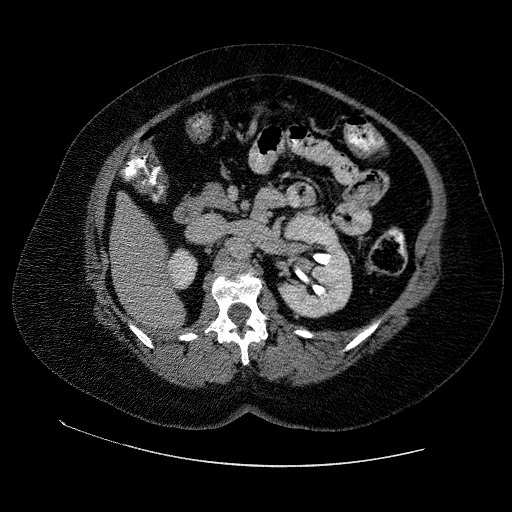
Picture 1: Contrast-enhanced CT (delayed phase), axial slice, soft-tissue window.
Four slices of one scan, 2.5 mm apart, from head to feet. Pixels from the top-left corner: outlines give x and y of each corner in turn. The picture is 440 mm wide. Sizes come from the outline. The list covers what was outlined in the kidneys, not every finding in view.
FINDINGS:
1. The picture shows the right kidney, 36 × 26 mm; <outline>179 248 189 251 197 263 195 277 187 288 182 289 175 288 169 277 167 266 168 259</outline>.
2. Left kidney: 92 mm in long axis; <outline>299 213 318 216 331 224 346 252 352 276 352 290 346 305 318 318 300 316 292 311 278 290 278 283 286 278 283 272 289 243 285 239 284 228 289 219</outline>.
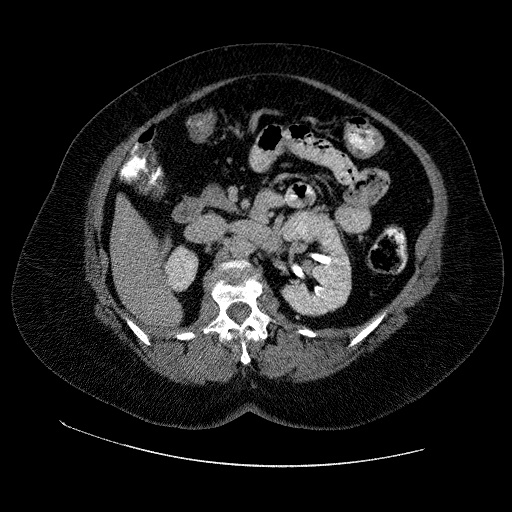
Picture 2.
FINDINGS:
1. The picture shows the right kidney (part 1 of 2), 13 × 6 mm; <outline>167 236 170 239 171 245 168 250 165 244 165 238</outline>.
2. Right kidney (part 2 of 2): 40 × 28 mm; <outline>180 245 194 251 198 262 195 277 188 288 176 291 167 283 164 265 170 252</outline>.
3. The picture shows the left kidney, 93 mm in long axis; <outline>300 210 308 210 325 216 332 221 339 234 351 268 351 290 346 303 334 311 318 316 300 314 293 310 280 291 285 284 289 283 289 279 296 277 289 267 288 274 285 274 288 245 281 236 280 230 288 216</outline>.
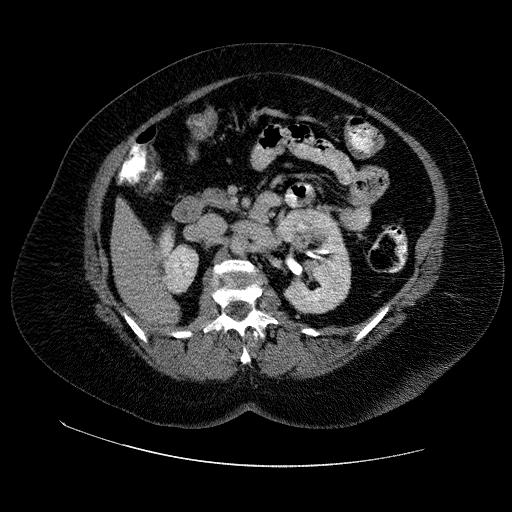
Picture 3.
FINDINGS:
1. Right kidney: 62 × 32 mm; <outline>167 223 174 226 175 245 187 244 198 256 195 276 186 291 180 293 168 291 162 281 164 272 157 239 162 227</outline>.
2. The left kidney is seen (93 × 63 mm); <outline>291 210 317 210 323 213 323 225 325 226 326 222 334 221 333 219 339 227 351 267 350 286 346 298 331 310 304 313 297 310 285 298 285 289 294 276 285 263 291 245 280 241 276 229 279 220</outline>.
3. The edge of the left renal mass (part 1 of 2) is seen (14 × 14 mm); <outline>319 228 323 228 326 234 326 239 325 241 319 243 312 238 311 234 313 231</outline>.
4. The edge of the left renal mass (part 2 of 2) is seen (12 mm in long axis); <outline>324 213 332 216 334 221 326 221 325 226 323 224</outline>.
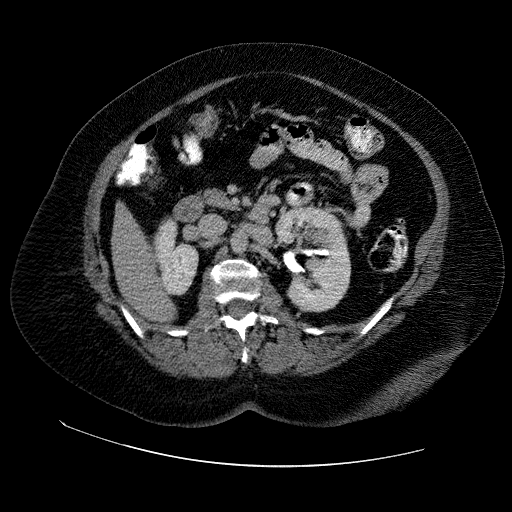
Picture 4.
FINDINGS:
1. The picture shows the right kidney, 69 × 37 mm; <outline>167 217 171 217 176 223 176 243 193 246 198 256 192 282 188 290 179 295 170 294 165 291 155 260 155 232 162 219</outline>.
2. The left kidney is seen (93 × 60 mm); <outline>310 206 322 210 315 222 305 229 306 236 314 245 329 246 332 243 333 234 338 236 343 232 346 237 351 268 348 287 339 303 325 311 302 311 292 304 286 294 292 274 285 265 284 254 295 243 285 247 279 243 275 227 279 216 287 210</outline>.
3. The edge of the left renal mass is seen (33 × 30 mm); <outline>324 211 339 219 343 231 338 235 333 234 332 243 329 245 314 244 306 234 307 227 315 222 319 213</outline>.